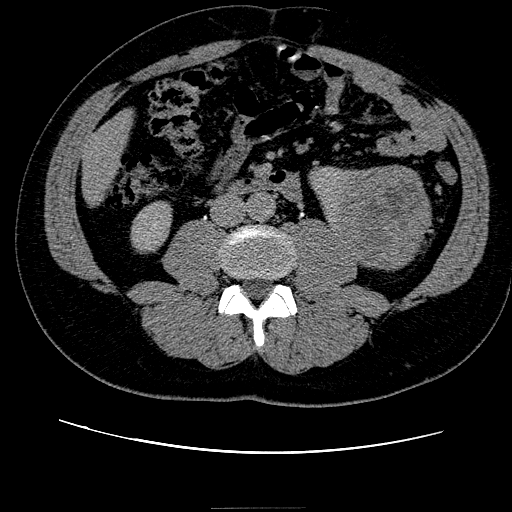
Picture 1: Contrast-enhanced CT (delayed phase), axial slice, soft-tissue window (W 300, L 70), mean of 5 thin slices.
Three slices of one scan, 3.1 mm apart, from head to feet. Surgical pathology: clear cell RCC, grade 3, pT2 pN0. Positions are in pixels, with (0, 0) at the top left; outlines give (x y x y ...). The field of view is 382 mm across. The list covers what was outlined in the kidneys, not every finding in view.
[{"finding": "right kidney", "details": "44 mm in long axis", "outline": "(155 201 168 202 172 208 172 219 166 240 155 251 136 252 130 238 134 217 145 206)"}, {"finding": "left kidney", "outline": "(319 166 351 170 336 194 328 222 308 177 310 170)"}, {"finding": "tumor in the left kidney", "details": "82 × 74 mm", "outline": "(396 164 417 172 429 200 431 225 424 234 419 252 402 267 386 270 360 265 339 244 329 225 332 204 341 183 352 170)"}]
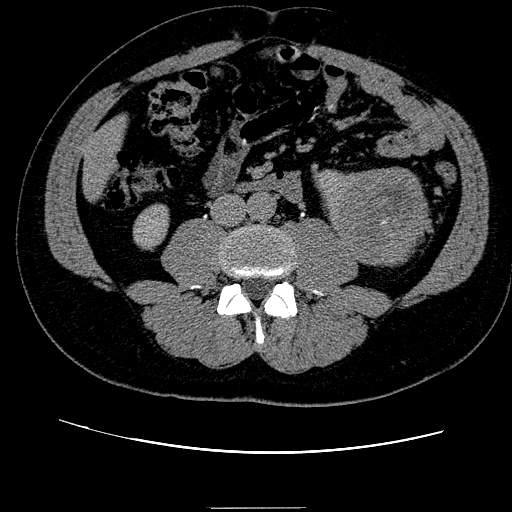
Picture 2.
[{"finding": "right kidney", "details": "38 × 26 mm", "outline": "(160 203 166 205 169 211 169 223 164 239 153 249 142 249 134 243 133 238 133 225 136 218 150 205)"}, {"finding": "left kidney", "outline": "(324 169 349 173 332 203 330 220 313 179 316 171)"}, {"finding": "tumor in the left kidney", "details": "79 × 74 mm", "outline": "(396 166 408 169 419 179 429 210 430 222 422 240 400 265 374 265 358 261 342 244 331 223 331 208 340 188 350 173)"}]
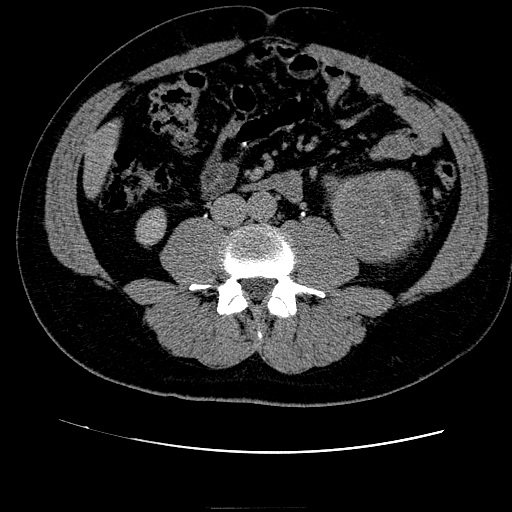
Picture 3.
[{"finding": "right kidney", "details": "33 × 23 mm", "outline": "(157 206 161 207 166 214 165 232 157 243 145 247 136 240 135 229 137 221 147 210)"}, {"finding": "left kidney", "outline": "(324 175 334 175 346 178 331 209 322 181)"}, {"finding": "tumor in the left kidney", "details": "75 mm in long axis", "outline": "(389 168 408 172 416 182 423 202 425 225 422 234 404 258 390 262 365 262 348 249 334 223 332 208 349 177)"}]